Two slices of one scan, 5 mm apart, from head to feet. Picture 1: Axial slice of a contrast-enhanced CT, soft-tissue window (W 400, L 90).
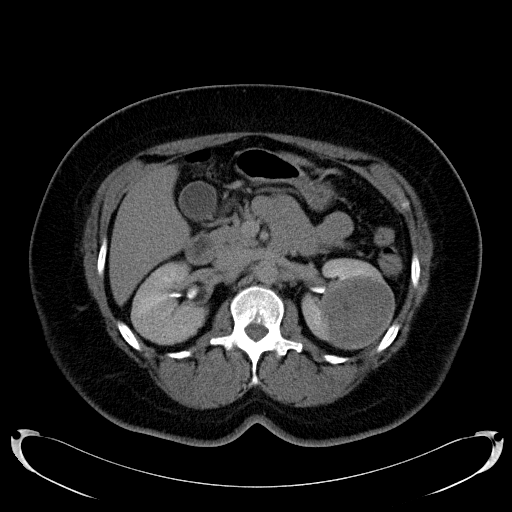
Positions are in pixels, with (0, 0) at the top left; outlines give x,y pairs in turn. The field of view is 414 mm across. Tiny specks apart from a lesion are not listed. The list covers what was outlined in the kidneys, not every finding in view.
- Right kidney: 71 × 61 mm, about 105 HU; outline (185,261,197,273,199,280,197,283,208,296,208,313,203,326,194,336,169,345,158,344,135,330,130,316,135,293,160,265)
- Left kidney: outline (336,258,352,258,371,264,386,283,370,275,353,275,329,284,321,300,321,312,326,325,328,341,316,337,307,325,301,309,301,299,307,290,307,284,315,270,320,271,326,260)
- Mass in the left kidney: 66 × 60 mm, averaging 50 HU; outline (353,276,370,276,386,284,392,292,394,308,390,322,378,340,364,347,345,349,329,343,327,336,327,324,322,313,322,299,329,284)
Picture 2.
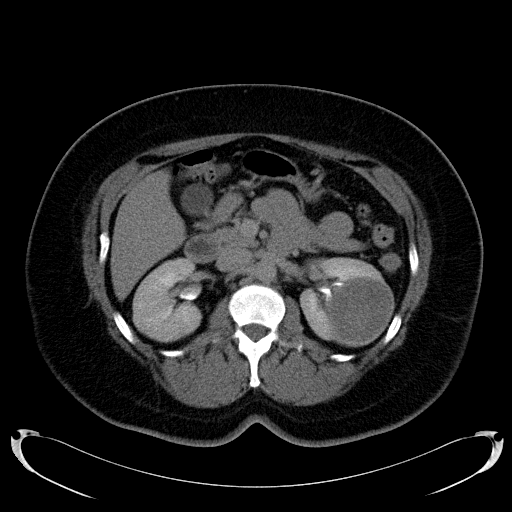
- Right kidney: 72 mm in long axis, averaging 115 HU; outline (185,258,195,264,198,273,200,292,194,301,202,315,200,323,193,333,181,339,169,342,151,339,140,333,133,322,132,304,135,291,142,279,160,263)
- Left kidney: outline (322,257,362,260,377,269,385,282,367,275,356,275,333,288,323,308,335,341,318,337,309,326,300,304,301,292,308,286,305,282,308,263)
- Mass in the left kidney: 62 × 53 mm, mean 50 HU; outline (356,276,367,276,386,283,392,293,394,307,387,325,377,338,359,346,347,346,336,341,324,308,333,288)
Tissue diagnosis of the mass in the left kidney: papillary renal cell carcinoma.